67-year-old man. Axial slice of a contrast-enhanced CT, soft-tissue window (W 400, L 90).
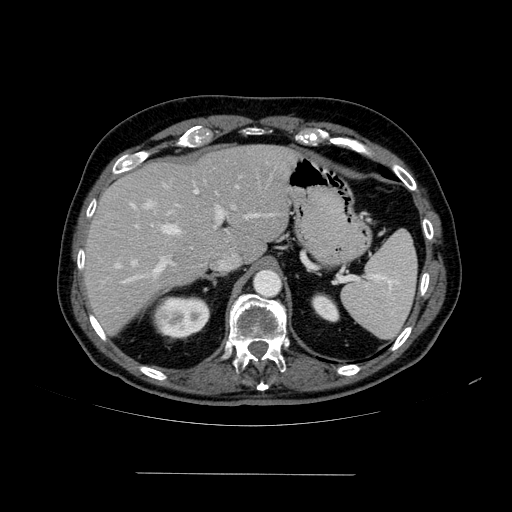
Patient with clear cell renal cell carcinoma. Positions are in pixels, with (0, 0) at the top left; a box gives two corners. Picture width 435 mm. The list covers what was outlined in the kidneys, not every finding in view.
FINDINGS:
1. The outer part of the mass in the right kidney is seen (6 mm in long axis); box x1=155 y1=315 x2=161 y2=321.
2. Right kidney: 49 mm in long axis; box x1=153 y1=296 x2=209 y2=338.
3. The picture shows the left kidney, 30 × 17 mm; box x1=311 y1=294 x2=339 y2=321.